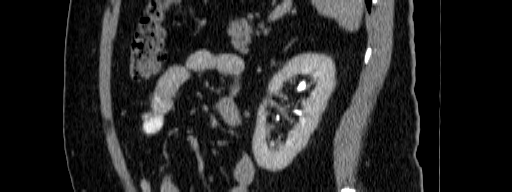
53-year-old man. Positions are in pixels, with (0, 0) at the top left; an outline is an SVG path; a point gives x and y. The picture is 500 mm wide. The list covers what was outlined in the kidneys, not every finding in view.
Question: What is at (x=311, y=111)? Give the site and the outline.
Answer: Left kidney; outline M309 51L330 56L336 70V86L306 147L279 171L261 168L254 158L252 139L257 110L266 93L271 77L298 54Z.
Contrast-enhanced CT, sagittal reformat, soft-tissue window.